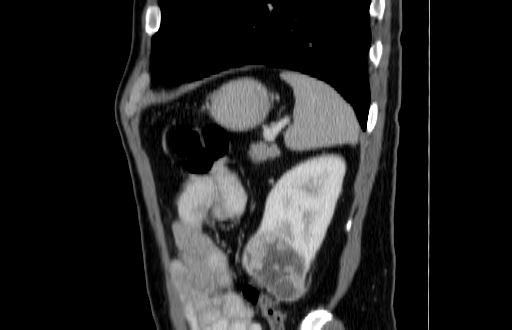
Sagittal reformat of a contrast-enhanced CT, soft-tissue window (W 400, L 90).
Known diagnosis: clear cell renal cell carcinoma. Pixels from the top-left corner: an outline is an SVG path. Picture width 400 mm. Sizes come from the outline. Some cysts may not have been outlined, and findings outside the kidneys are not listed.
- Tumor in the left kidney: 63 × 46 mm, averaging 85 HU; outline M257 231H281L291 246L309 260L310 264L305 277L306 291L297 300H279L266 289L252 284V276L241 261L246 244Z
- Left kidney: averaging 190 HU; outline M336 154L345 161L342 188L323 242L311 261L291 246L282 231L260 230L258 227L267 196L283 173L310 157Z